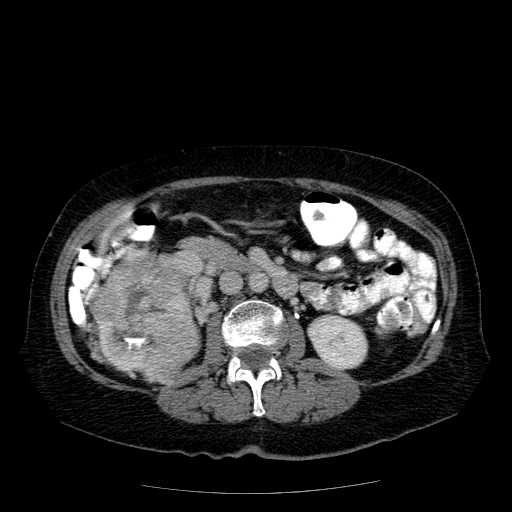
Picture 1: Axial slice of a delayed-phase CT, soft-tissue window (W 400, L 90).
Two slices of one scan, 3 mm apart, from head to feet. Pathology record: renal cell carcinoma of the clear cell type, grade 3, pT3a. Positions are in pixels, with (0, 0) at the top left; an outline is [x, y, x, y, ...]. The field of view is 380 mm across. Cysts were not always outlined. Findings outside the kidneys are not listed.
- Right kidney: 47 × 31 mm, averaging 155 HU; outline [104, 325, 151, 341, 147, 369, 123, 371, 110, 365, 101, 351, 99, 326]
- Tumor in the right kidney: 98 × 74 mm, averaging 120 HU; outline [145, 252, 152, 252, 157, 257, 165, 259, 187, 277, 186, 289, 192, 317, 199, 334, 197, 353, 166, 382, 150, 380, 143, 373, 148, 368, 151, 341, 104, 324, 98, 328, 90, 311, 91, 299, 108, 281, 116, 265, 126, 258]
- Left kidney: 49 × 37 mm, mean 180 HU; outline [322, 315, 336, 315, 357, 324, 367, 344, 363, 362, 355, 367, 345, 369, 334, 368, 325, 363, 314, 350, 307, 333, 310, 322]
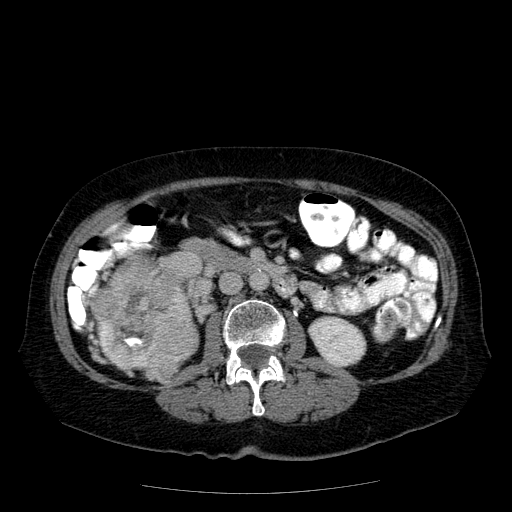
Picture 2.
- Right kidney: 47 mm in long axis, mean 165 HU; outline [109, 324, 150, 339, 154, 351, 148, 366, 143, 369, 122, 369, 111, 364, 101, 349, 99, 325]
- Tumor in the right kidney: 94 mm in long axis, mean 120 HU; outline [143, 256, 163, 262, 185, 281, 185, 293, 197, 332, 196, 349, 171, 377, 163, 380, 148, 376, 144, 370, 155, 351, 150, 339, 109, 323, 99, 324, 91, 308, 95, 297, 108, 286, 117, 268]
- Left kidney: 46 × 35 mm, about 180 HU; outline [323, 316, 332, 316, 354, 324, 359, 329, 365, 341, 364, 354, 356, 363, 336, 366, 330, 364, 320, 356, 310, 337, 308, 329, 312, 322]